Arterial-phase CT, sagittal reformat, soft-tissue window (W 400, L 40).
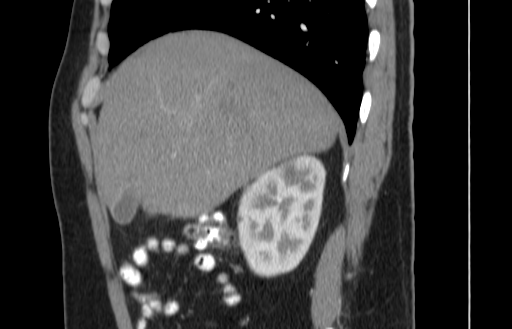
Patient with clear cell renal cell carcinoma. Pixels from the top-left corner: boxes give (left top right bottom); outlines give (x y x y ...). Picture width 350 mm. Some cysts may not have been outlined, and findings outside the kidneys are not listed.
FINDINGS:
1. Outer part of the right renal mass: 6 mm in long axis; box (244 186 250 192).
2. Right kidney: 91 × 58 mm; outline (299 155 313 155 324 164 326 175 322 208 312 242 301 261 292 271 273 277 261 277 249 268 239 242 237 221 244 219 237 213 242 190 247 192 251 189 249 184 261 173 287 159).